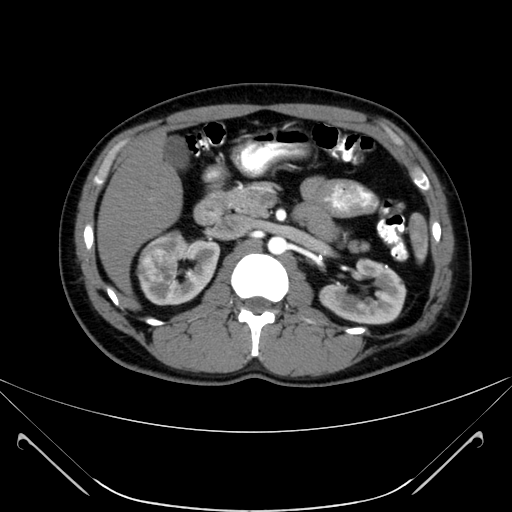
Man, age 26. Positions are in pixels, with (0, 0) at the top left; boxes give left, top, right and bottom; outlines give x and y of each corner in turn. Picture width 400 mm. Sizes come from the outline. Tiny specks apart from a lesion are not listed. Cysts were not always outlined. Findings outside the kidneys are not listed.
[{"finding": "tumor in the upper pole of the right kidney", "details": "3.4 cm in long axis", "outline": "<outline>157 246 172 252 177 260 176 276 168 282 151 282 137 275 136 271 141 252 145 249</outline>"}, {"finding": "cyst in the upper pole of the right kidney", "details": "0.8 × 0.6 cm", "box": "<box>171 230 180 237</box>"}, {"finding": "right kidney", "outline": "<outline>169 232 171 237 180 234 188 243 201 239 216 242 220 250 215 270 196 297 178 304 161 305 145 297 138 276 150 283 168 283 178 271 178 260 172 251 157 245 142 251 150 242</outline>"}, {"finding": "left kidney", "outline": "<outline>365 258 381 263 395 271 401 279 399 284 404 285 405 295 400 311 393 321 386 323 358 323 337 315 325 307 319 298 320 291 325 285 337 281 348 286 347 293 361 300 367 297 375 299 374 293 378 288 373 285 373 278 356 279 351 273 355 269 358 260</outline>"}]
Pathology of the tumor in the upper pole of the right kidney: clear cell renal cell carcinoma.
Axial slice of a contrast-enhanced CT (arterial phase), soft-tissue window (W 350, L 50), mean of 3 thin slices.